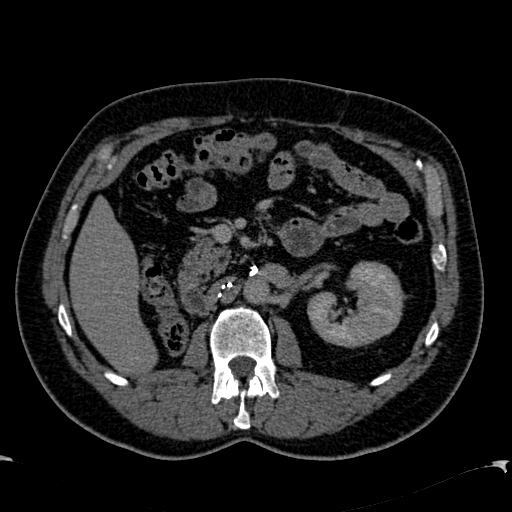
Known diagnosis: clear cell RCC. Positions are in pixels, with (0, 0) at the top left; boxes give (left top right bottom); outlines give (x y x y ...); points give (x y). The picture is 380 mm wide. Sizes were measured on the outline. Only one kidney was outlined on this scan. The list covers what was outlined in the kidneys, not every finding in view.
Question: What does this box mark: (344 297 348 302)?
Answer: Left kidney (part 1 of 2), 4 mm in long axis.
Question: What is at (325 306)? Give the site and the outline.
Answer: Left kidney (part 2 of 2), 74 × 60 mm; outline (362 261 387 265 397 277 404 294 401 315 396 327 375 341 353 348 322 340 307 314 308 299 319 292 327 291 337 298 335 308 348 307 355 310 356 294 345 283 352 267).
Contrast-enhanced CT (delayed phase), axial slice, soft-tissue window, mean of 3 thin slices.